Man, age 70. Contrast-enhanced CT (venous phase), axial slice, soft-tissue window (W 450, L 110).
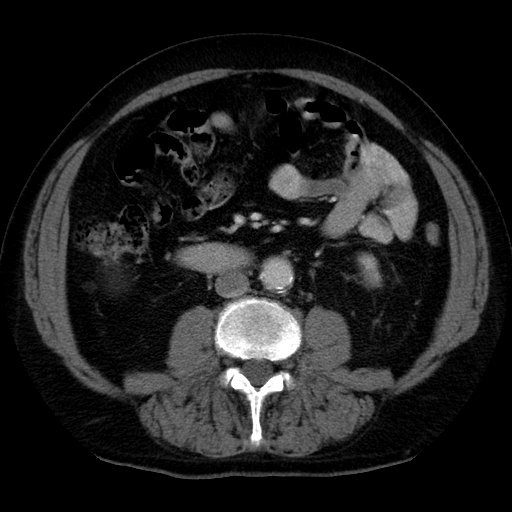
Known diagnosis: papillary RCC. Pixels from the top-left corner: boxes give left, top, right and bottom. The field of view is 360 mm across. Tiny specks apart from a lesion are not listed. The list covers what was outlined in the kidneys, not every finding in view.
The outer part of the right renal cyst is seen (1.2 cm in long axis); <box>110 270 121 285</box>. The picture shows the left kidney, 2.8 × 1.6 cm; <box>356 252 382 287</box>.